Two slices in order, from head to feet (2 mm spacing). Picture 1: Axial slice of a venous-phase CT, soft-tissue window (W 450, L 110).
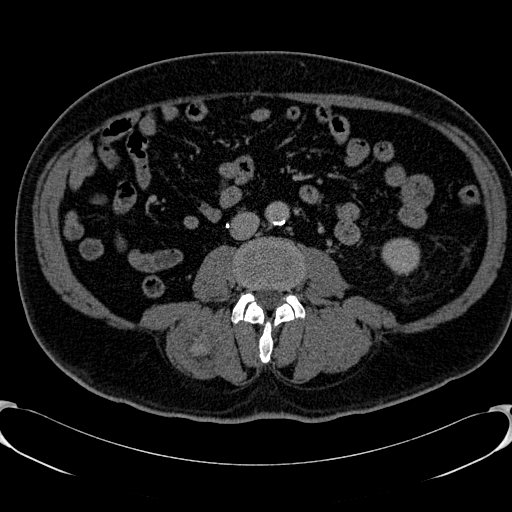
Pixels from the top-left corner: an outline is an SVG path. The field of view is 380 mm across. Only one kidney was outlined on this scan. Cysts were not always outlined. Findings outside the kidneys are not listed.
FINDINGS: The picture shows the left kidney, 30 × 28 mm, about 100 HU; outline M406 237L412 240L418 246V265L407 274H397L395 273L382 259L381 254L383 246L392 238Z.
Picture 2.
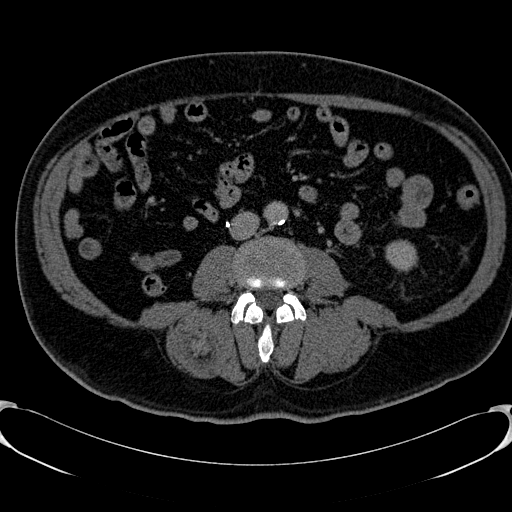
FINDINGS: The picture shows the left kidney, 26 × 23 mm, mean 100 HU; outline M395 240H407L415 249L417 258L415 266L407 271L397 270L389 264L385 257V248Z.